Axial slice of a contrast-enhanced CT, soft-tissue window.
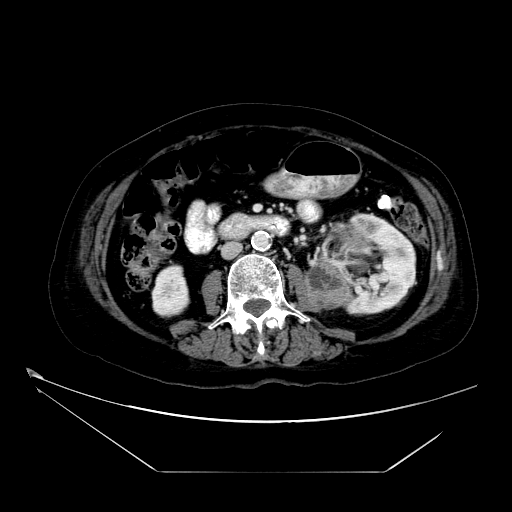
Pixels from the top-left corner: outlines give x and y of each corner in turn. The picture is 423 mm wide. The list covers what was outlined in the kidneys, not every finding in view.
| Finding | Details | Position |
|---|---|---|
| Right kidney | 46 × 33 mm | <outline>175 264 180 265 188 290 189 303 181 313 163 317 153 310 152 292 155 279 164 268</outline> |
| Edge of the region outlined for the tumor in the left kidney | – | <outline>349 222 363 231 368 240 363 253 350 257 354 259 350 262 356 264 356 270 349 277 352 298 344 308 311 310 303 297 305 272 320 255 332 248 332 229 334 223</outline> |
| Left kidney | 86 × 56 mm | <outline>358 213 372 213 395 226 411 242 416 257 415 283 395 306 368 314 350 314 345 309 353 298 350 277 356 270 356 264 350 262 354 259 351 257 363 253 369 241 363 231 350 222 350 217</outline> |